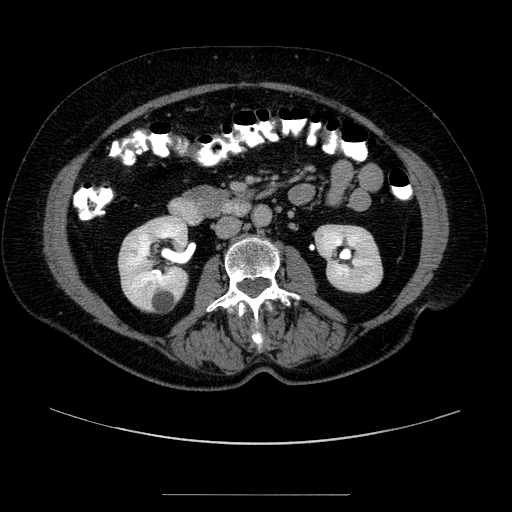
Picture 1: Contrast-enhanced CT (delayed phase), axial slice, soft-tissue window (W 400, L 90).
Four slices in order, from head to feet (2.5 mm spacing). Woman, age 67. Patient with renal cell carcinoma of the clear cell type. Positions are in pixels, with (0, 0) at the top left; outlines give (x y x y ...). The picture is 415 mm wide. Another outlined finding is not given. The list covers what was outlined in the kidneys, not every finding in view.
FINDINGS:
1. The picture shows the right kidney, 82 × 61 mm; outline (155 217 179 217 187 227 188 260 183 267 188 274 187 285 175 304 172 292 156 290 150 301 155 312 145 312 131 303 121 289 118 272 121 243 131 230).
2. Right renal cyst: 21 mm in long axis, about 25 HU; outline (158 289 171 292 174 298 173 307 164 313 155 312 151 302 154 292).
3. The left kidney is seen (68 × 52 mm); outline (327 224 353 225 364 228 372 234 377 244 382 267 382 278 376 288 364 292 342 291 329 283 326 274 327 262 317 252 314 232 319 226).
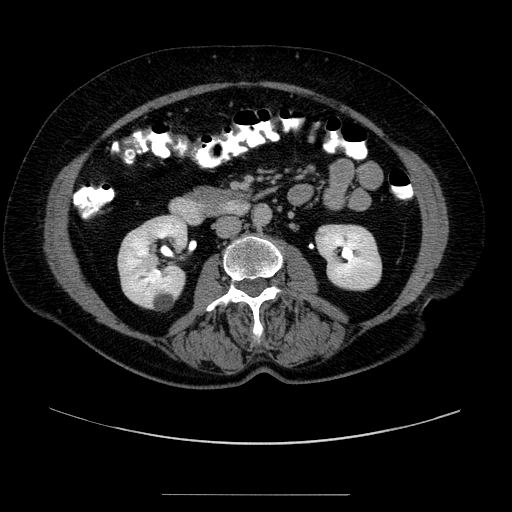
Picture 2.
FINDINGS:
1. Right kidney: 80 × 60 mm; outline (173 215 180 217 187 227 188 243 183 251 184 259 179 265 185 272 185 283 177 300 168 292 158 291 152 299 154 309 143 308 131 302 121 289 117 265 118 250 124 237 130 230 151 218).
2. The picture shows a right renal cyst, 19 mm in long axis, mean 25 HU; outline (158 292 168 292 173 296 174 302 166 311 155 310 153 306 154 296).
3. Left kidney: 66 mm in long axis; outline (327 224 352 224 372 233 382 267 376 286 365 291 342 289 329 281 326 273 326 262 316 247 315 236 318 227).
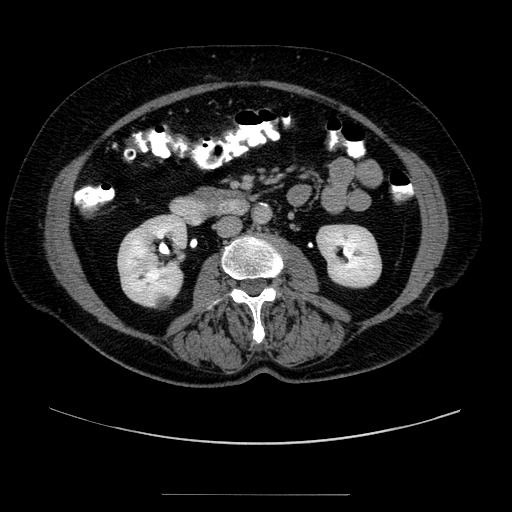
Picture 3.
FINDINGS:
1. Right kidney: 79 mm in long axis; outline (160 215 175 215 183 220 187 232 185 258 179 265 183 274 180 290 173 299 167 294 159 295 154 301 154 308 135 303 124 294 120 285 117 265 119 245 130 230 144 221).
2. Right renal cyst: 16 mm in long axis; outline (164 294 167 295 172 300 171 303 165 309 159 309 155 308 155 301 160 295).
3. Left kidney: 64 mm in long axis; outline (331 224 354 224 369 230 377 242 381 260 381 272 377 282 366 288 355 289 341 286 331 280 327 272 326 262 316 244 317 230 322 226).
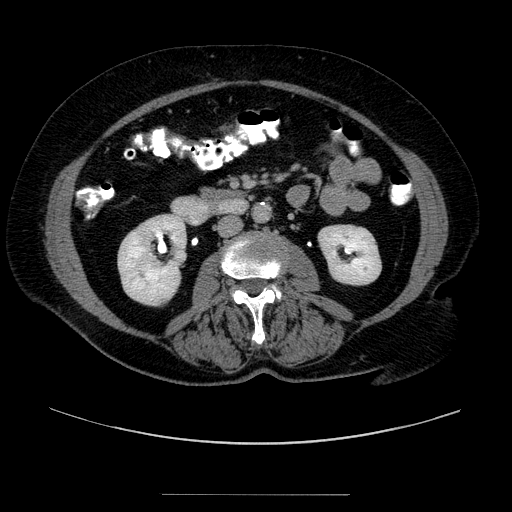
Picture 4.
FINDINGS:
1. The picture shows the right kidney, 78 × 58 mm; outline (161 214 172 214 182 219 187 239 187 255 184 266 179 268 181 277 178 289 167 303 159 306 137 302 122 288 117 265 120 242 144 220).
2. Left kidney: 62 mm in long axis; outline (351 224 369 230 377 243 381 262 377 279 357 286 331 278 317 241 319 230 329 225).